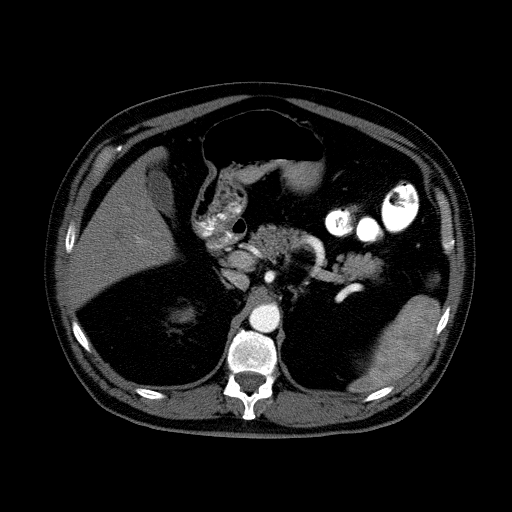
Axial slice of a contrast-enhanced CT, soft-tissue window (W 400, L 90).
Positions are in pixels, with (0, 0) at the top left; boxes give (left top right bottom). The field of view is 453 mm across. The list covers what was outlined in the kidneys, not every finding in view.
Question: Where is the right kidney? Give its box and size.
Answer: Box (170 307 194 322), 23 × 12 mm, averaging 10 HU.